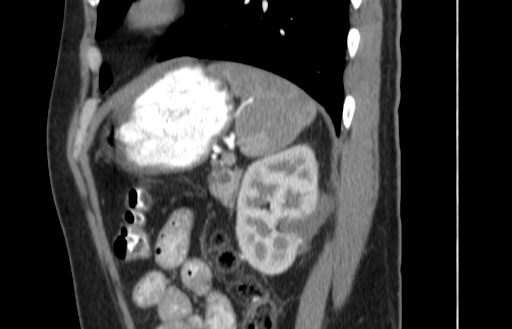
Sagittal reformat of a contrast-enhanced CT (arterial phase), soft-tissue window (W 400, L 40).
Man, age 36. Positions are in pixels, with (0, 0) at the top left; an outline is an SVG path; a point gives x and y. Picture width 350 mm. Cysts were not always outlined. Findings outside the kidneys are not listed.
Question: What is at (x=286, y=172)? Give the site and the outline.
Answer: Left kidney, 94 mm in long axis; outline M298 143H305L312 148L317 165V200L314 215L298 218L293 225L294 233L301 241L299 243L292 264L278 274H264L252 268L242 255L236 236L237 200L241 181L252 162Z.